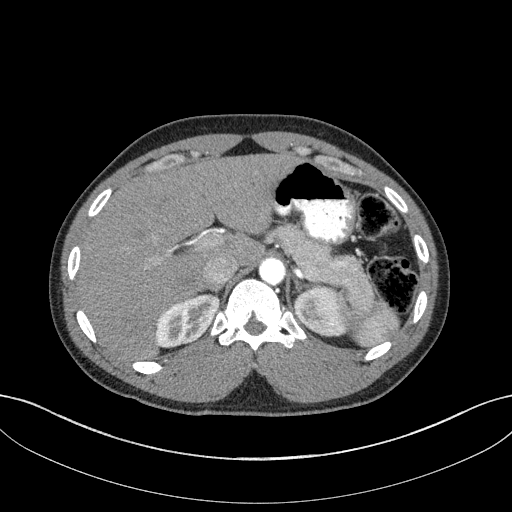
Picture 1: Arterial-phase CT, axial slice, soft-tissue window (W 400, L 40).
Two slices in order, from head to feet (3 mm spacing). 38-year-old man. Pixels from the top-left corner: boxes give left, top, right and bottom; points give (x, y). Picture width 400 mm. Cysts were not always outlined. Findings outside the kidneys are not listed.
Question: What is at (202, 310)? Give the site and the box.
Answer: Right kidney, 60 × 33 mm; <box>156 295 218 347</box>.
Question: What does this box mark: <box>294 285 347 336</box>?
Answer: Left kidney, 48 × 38 mm, averaging 130 HU.
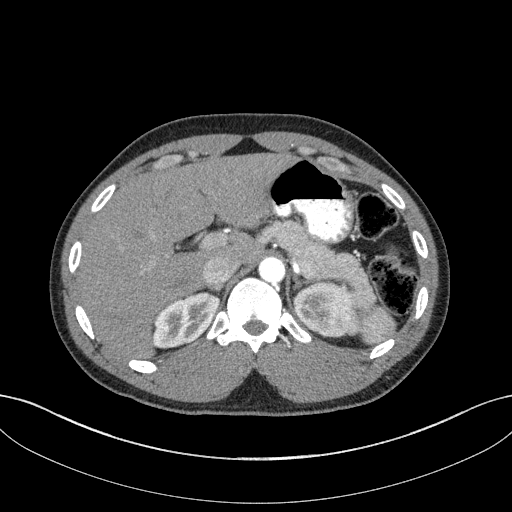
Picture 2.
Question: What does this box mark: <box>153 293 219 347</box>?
Answer: Right kidney, 62 mm in long axis.
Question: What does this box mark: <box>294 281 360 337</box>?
Answer: Left kidney, 57 mm in long axis, averaging 120 HU.